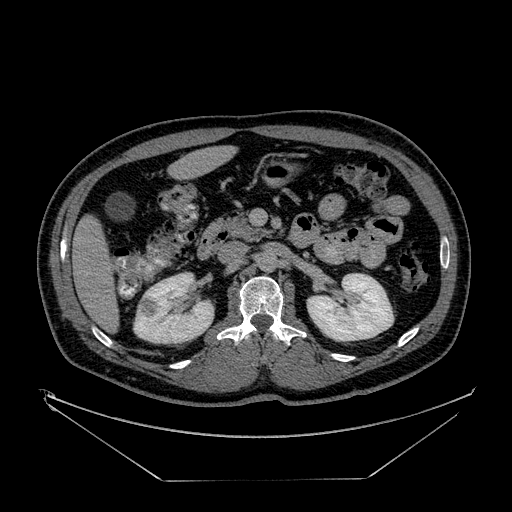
Picture 1: Contrast-enhanced CT, axial slice, soft-tissue window (W 400, L 90).
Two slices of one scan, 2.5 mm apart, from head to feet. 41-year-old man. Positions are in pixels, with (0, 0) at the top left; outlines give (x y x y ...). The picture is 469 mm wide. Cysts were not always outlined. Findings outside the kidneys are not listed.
[{"finding": "region outlined for the mass in the middle part of the right kidney", "outline": "(143 297 154 298 159 305 155 315 151 317 145 317 138 308 139 301)"}, {"finding": "right kidney", "details": "78 × 63 mm", "outline": "(192 272 201 286 203 297 209 298 214 304 214 317 210 327 191 341 176 345 155 344 137 337 133 329 137 307 145 317 150 318 160 306 154 297 142 297 147 288 175 274)"}, {"finding": "left kidney", "details": "84 mm in long axis", "outline": "(346 274 368 274 386 292 394 315 392 326 377 336 357 341 335 341 325 336 310 318 306 299 333 283 339 286)"}]
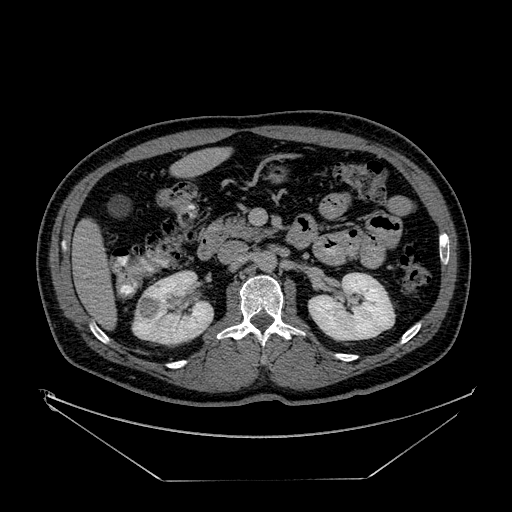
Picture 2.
[{"finding": "region outlined for the mass in the middle part of the right kidney", "outline": "(142 296 152 296 160 301 160 308 153 318 143 318 138 312 138 301)"}, {"finding": "right kidney", "details": "80 mm in long axis", "outline": "(184 270 195 272 201 285 202 294 214 310 212 321 205 331 190 341 176 345 162 345 134 335 132 324 136 307 142 318 149 319 155 317 161 307 158 298 141 296 143 291 172 274)"}, {"finding": "left kidney", "details": "83 × 65 mm", "outline": "(348 273 368 274 387 292 395 313 393 325 377 336 361 340 337 341 325 335 310 316 307 305 309 299 323 293 325 288 340 281)"}]
The mass in the middle part of the right kidney proved to be clear cell RCC.